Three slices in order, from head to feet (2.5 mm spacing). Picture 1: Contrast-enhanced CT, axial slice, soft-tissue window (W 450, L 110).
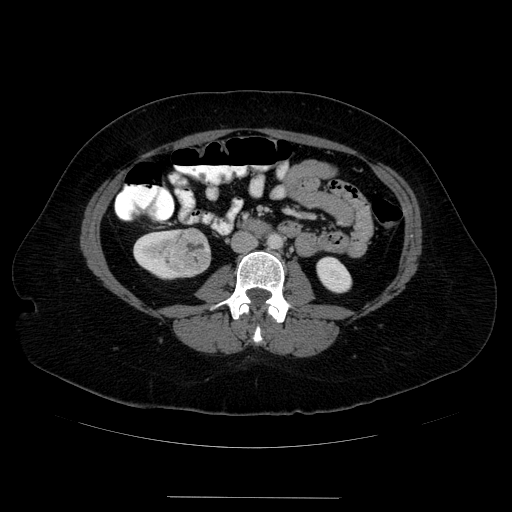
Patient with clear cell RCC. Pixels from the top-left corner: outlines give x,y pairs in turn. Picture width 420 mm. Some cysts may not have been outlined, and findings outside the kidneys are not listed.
| Finding | Details | Position |
|---|---|---|
| Right kidney | about 210 HU | outline (181,230,176,237,168,242,165,248,165,260,172,271,184,277,166,280,146,271,134,259,133,249,135,241,143,235,153,231) |
| Region outlined for the mass in the lower pole of the right kidney | – | outline (195,228,206,237,211,259,208,267,204,272,185,277,169,268,166,260,166,248,169,241,176,237,182,230) |
| Left kidney | 35 × 25 mm, averaging 220 HU | outline (331,256,336,258,346,266,352,282,350,288,344,293,334,293,327,290,319,281,315,267,316,262,321,258) |
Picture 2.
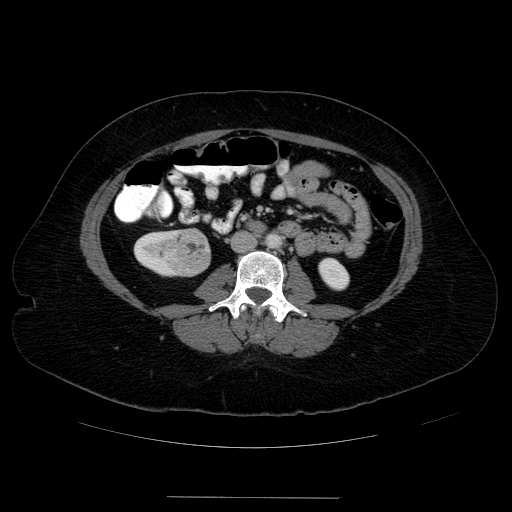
| Finding | Details | Position |
|---|---|---|
| Right kidney | 47 × 42 mm, mean 205 HU | outline (181,230,176,238,168,241,165,247,168,265,180,276,162,276,142,265,134,256,135,241,153,231) |
| Region outlined for the mass in the lower pole of the right kidney | – | outline (195,228,203,232,207,238,210,250,210,261,208,268,202,272,191,276,181,276,169,267,166,259,166,246,169,241,176,238,182,230) |
| Left kidney | 32 × 22 mm, about 215 HU | outline (327,257,334,258,345,266,349,276,349,282,345,289,336,291,326,286,322,280,317,267,318,263,322,259) |
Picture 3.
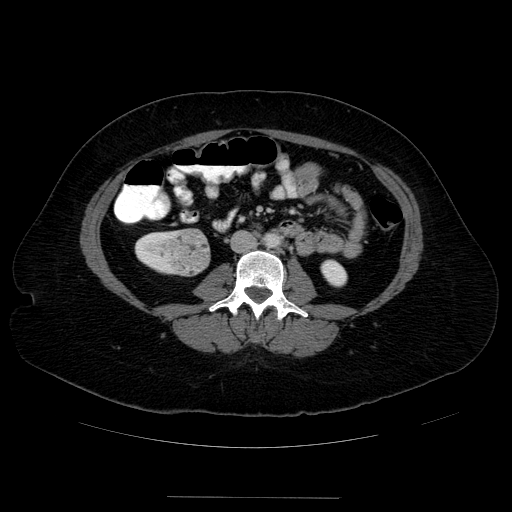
| Finding | Details | Position |
|---|---|---|
| Right kidney | 43 mm in long axis, about 205 HU | outline (180,230,176,238,168,241,165,247,167,261,176,274,156,272,138,261,134,251,135,242,150,232) |
| Region outlined for the mass in the lower pole of the right kidney | – | outline (193,228,201,230,206,236,210,258,208,266,201,272,186,276,177,274,170,268,167,260,166,247,168,241,176,238,181,230) |
| Left kidney | 27 × 20 mm, averaging 210 HU | outline (326,259,333,259,340,263,344,267,346,271,347,279,345,285,342,287,334,287,326,282,320,271,320,264) |